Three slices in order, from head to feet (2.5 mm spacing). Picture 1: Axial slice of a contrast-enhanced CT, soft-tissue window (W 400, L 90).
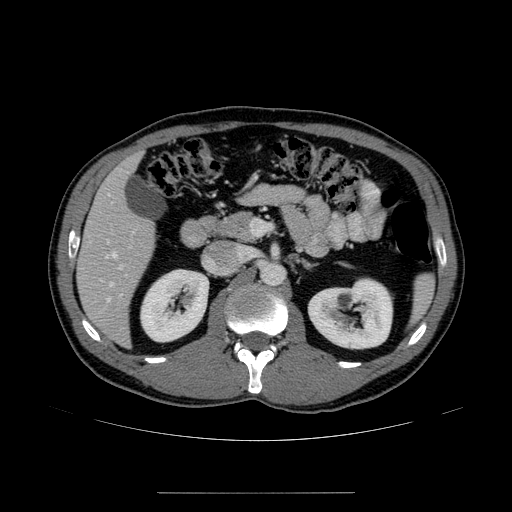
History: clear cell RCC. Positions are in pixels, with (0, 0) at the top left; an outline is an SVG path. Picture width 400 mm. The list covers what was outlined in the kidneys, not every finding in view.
FINDINGS:
1. Right kidney: 66 mm in long axis; outline M177 269L203 274L209 286L204 315L200 322L186 335L170 342L162 343L151 339L140 323V308L151 284L159 276Z.
2. The picture shows the left kidney, 68 × 59 mm; outline M359 278H372L386 287L392 300V323L385 341L375 347L356 349L338 346L325 339L309 318L307 307L309 300L324 289L349 288Z.
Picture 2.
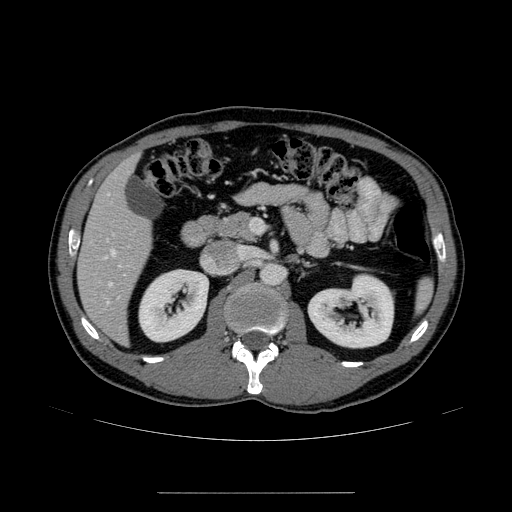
FINDINGS:
1. The picture shows the right kidney, 67 × 49 mm; outline M176 269L196 271L207 276L206 303L199 323L185 335L171 341L155 342L147 338L139 324L138 309L149 283L157 276Z.
2. Left kidney: 69 × 59 mm; outline M354 276H374L388 286L394 300V317L387 340L372 347H343L330 341L309 318L307 307L309 300L317 292L328 288H348Z.
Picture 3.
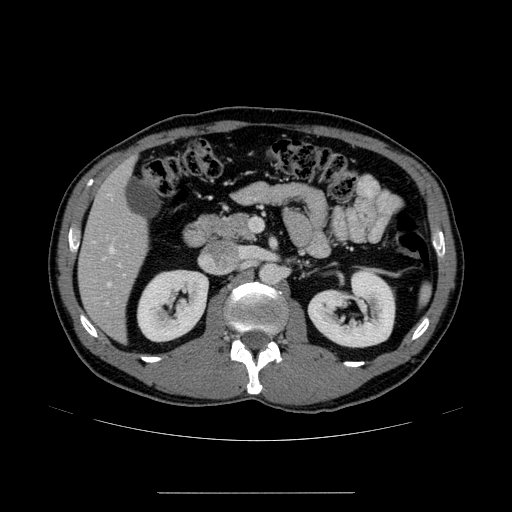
FINDINGS:
1. The picture shows the right kidney, 67 × 50 mm, averaging 175 HU; outline M173 270L196 271L206 276L208 288L204 312L191 330L177 338L162 342L152 341L142 334L137 323V306L144 288L153 276L161 272Z.
2. Left kidney: 70 mm in long axis; outline M369 269L384 279L393 292L395 317L391 333L387 340L372 346H342L327 338L315 326L307 312L308 304L315 295L325 290L350 292L352 273Z.